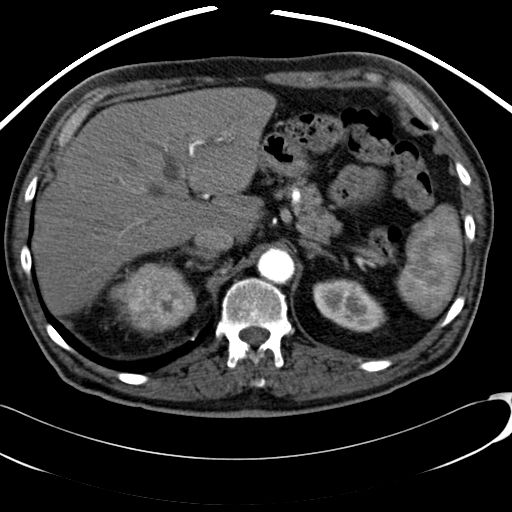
Contrast-enhanced CT (arterial phase), axial slice, soft-tissue window.
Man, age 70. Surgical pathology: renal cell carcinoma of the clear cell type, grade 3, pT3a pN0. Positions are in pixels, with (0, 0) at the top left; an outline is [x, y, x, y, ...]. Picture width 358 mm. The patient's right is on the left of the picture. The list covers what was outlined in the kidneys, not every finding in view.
| Finding | Details | Position |
|---|---|---|
| Mass in the right kidney | 62 × 50 mm | outline [146, 263, 165, 263, 176, 268, 191, 286, 195, 297, 195, 310, 186, 321, 171, 329, 157, 333, 150, 331, 143, 333, 120, 320, 113, 302, 108, 295, 110, 287, 126, 278, 132, 271] |
| Left kidney | 57 × 33 mm | outline [332, 279, 356, 281, 379, 302, 384, 309, 386, 320, 381, 326, 368, 331, 343, 327, 326, 318, 316, 307, 312, 291, 313, 285, 317, 282] |